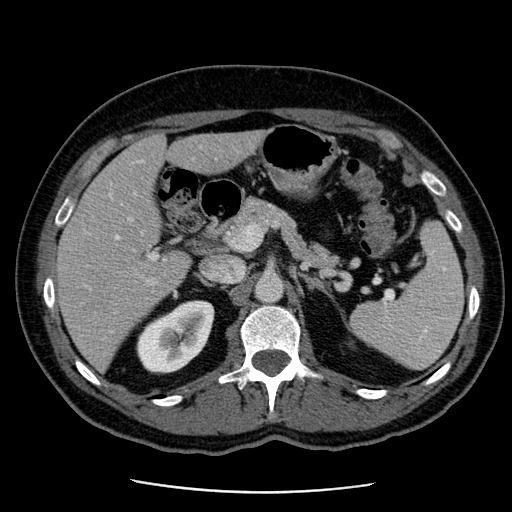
Picture 1: Contrast-enhanced CT, axial slice, soft-tissue window (W 450, L 110).
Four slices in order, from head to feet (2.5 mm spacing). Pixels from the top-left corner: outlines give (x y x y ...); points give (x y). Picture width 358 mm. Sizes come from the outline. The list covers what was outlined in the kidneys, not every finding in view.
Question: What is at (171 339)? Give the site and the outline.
Answer: Right kidney, 65 × 40 mm; outline (209 301 215 312 202 351 186 366 175 371 153 372 145 369 136 350 138 337 144 327 183 302).
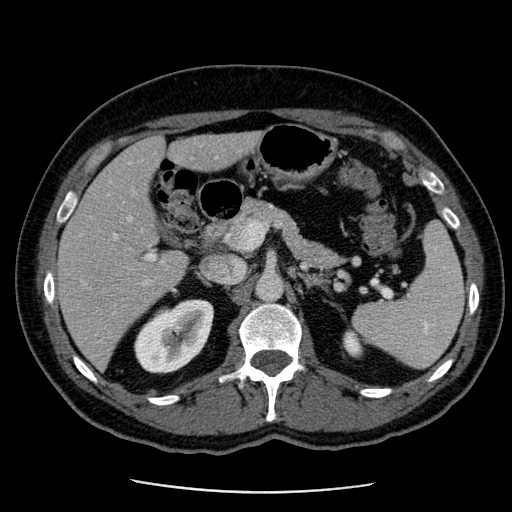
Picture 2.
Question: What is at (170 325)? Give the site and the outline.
Answer: Right kidney, 66 mm in long axis; outline (202 299 209 301 213 309 209 335 201 352 187 365 170 372 151 372 139 365 134 343 139 330 154 314 184 300).
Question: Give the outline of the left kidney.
Answer: Outline (346 330 354 331 363 346 363 353 359 357 355 357 350 355 343 348 342 338), 21 mm in long axis, about 195 HU.
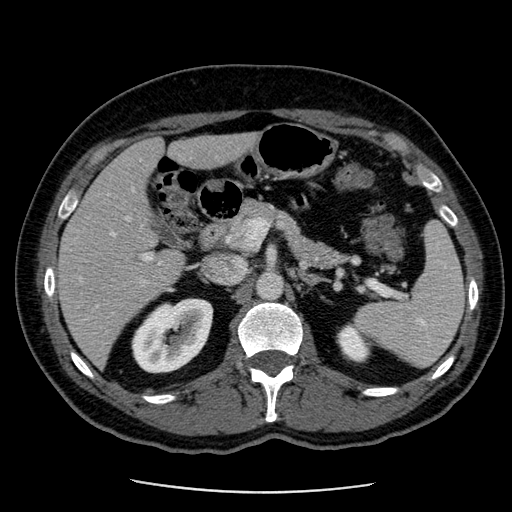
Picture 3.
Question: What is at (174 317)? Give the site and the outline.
Answer: Right kidney, 67 × 45 mm; outline (186 298 208 300 212 308 209 334 200 352 189 363 166 372 149 372 137 365 133 355 132 340 136 329 148 313 166 302 174 305).
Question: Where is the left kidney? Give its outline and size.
Answer: Outline (347 324 353 325 370 347 370 354 365 362 355 362 342 354 336 340 337 332 342 326), 30 × 19 mm, mean 225 HU.
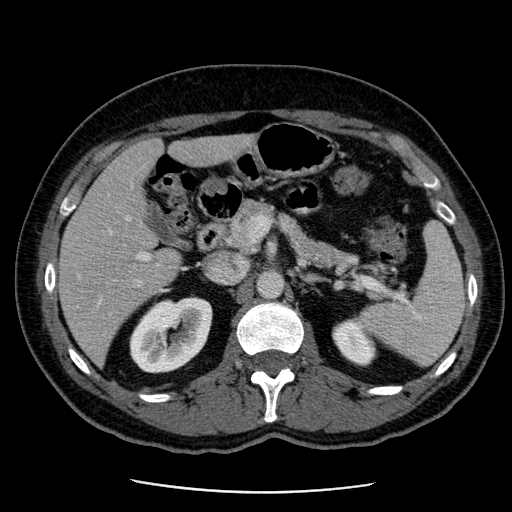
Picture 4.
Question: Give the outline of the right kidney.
Answer: Outline (188 297 209 301 212 317 207 339 202 349 186 364 170 371 149 372 134 363 130 352 130 339 140 319 152 306 162 300 177 301), 68 × 46 mm.
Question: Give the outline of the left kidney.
Answer: Outline (351 319 356 321 373 341 375 354 368 364 359 365 342 356 331 335 332 328 338 323), 36 × 23 mm, averaging 225 HU.